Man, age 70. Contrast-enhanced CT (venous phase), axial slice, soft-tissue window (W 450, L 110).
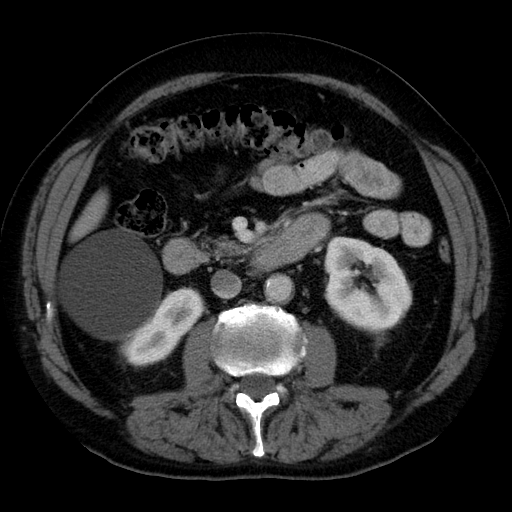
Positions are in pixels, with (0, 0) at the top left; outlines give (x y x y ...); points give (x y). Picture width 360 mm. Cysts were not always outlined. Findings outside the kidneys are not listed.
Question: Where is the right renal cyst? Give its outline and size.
Answer: Outline (118 228 133 232 154 254 161 271 162 286 160 302 154 316 127 337 110 340 96 337 83 330 69 316 59 301 56 284 64 259 76 245 98 232), 80 × 74 mm, averaging 10 HU.
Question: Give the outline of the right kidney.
Answer: Outline (184 287 197 290 204 303 202 314 182 336 172 353 161 361 142 367 127 364 118 353 118 340 128 337 154 316 167 293), mean 180 HU.
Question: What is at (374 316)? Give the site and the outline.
Answer: Left kidney, 76 mm in long axis; outline (347 237 363 240 383 248 395 258 412 292 412 303 400 323 390 329 371 333 357 329 341 319 327 304 324 296 328 276 324 268 327 244 332 238).